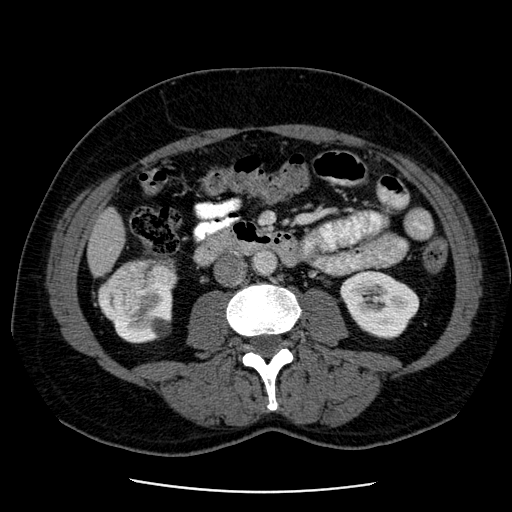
Picture 1: Contrast-enhanced CT, axial slice, soft-tissue window.
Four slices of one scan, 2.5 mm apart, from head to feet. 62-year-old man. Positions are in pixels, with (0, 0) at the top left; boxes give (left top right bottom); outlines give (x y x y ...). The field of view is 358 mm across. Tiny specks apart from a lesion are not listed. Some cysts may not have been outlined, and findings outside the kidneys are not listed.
[{"finding": "tumor in the right kidney", "details": "62 × 33 mm", "outline": "(147 258 173 260 177 279 170 289 152 295 147 306 128 318 110 319 102 313 98 303 99 287 121 264)"}, {"finding": "right kidney", "outline": "(175 285 171 322 156 315 149 321 150 327 158 339 133 343 117 336 108 319 128 319 147 306 152 295)"}, {"finding": "right renal cyst", "details": "17 × 14 mm", "outline": "(156 316 162 317 170 322 171 326 170 333 160 338 153 334 150 327 150 321 153 317)"}, {"finding": "left kidney", "details": "57 mm in long axis", "outline": "(365 271 385 273 411 288 418 298 417 310 398 336 392 338 374 336 360 328 347 309 340 292 345 279)"}]
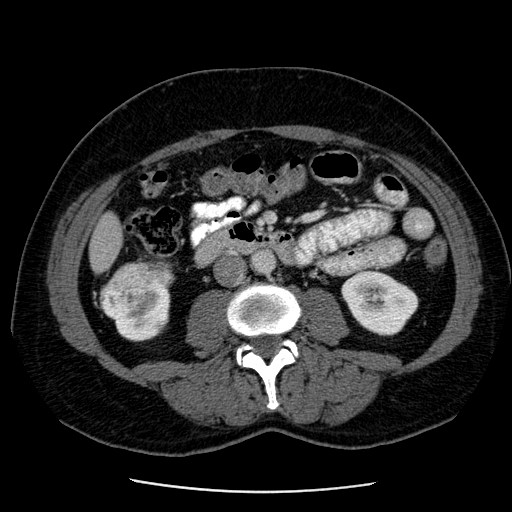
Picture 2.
[{"finding": "tumor in the right kidney", "details": "58 mm in long axis", "outline": "(130 262 166 262 170 264 174 277 173 282 170 285 154 287 148 292 144 304 138 310 119 318 107 315 102 311 99 299 101 287 120 266)"}, {"finding": "right kidney", "outline": "(170 286 170 316 166 325 161 327 161 334 149 340 132 341 118 334 113 321 104 313 119 319 144 305 148 293 154 288)"}, {"finding": "edge of the right renal cyst", "details": "4 mm in long axis", "box": "(161 326 166 331)"}, {"finding": "left kidney", "details": "55 × 42 mm", "outline": "(379 271 410 287 417 297 417 307 398 333 387 336 375 334 354 318 342 296 343 282 359 272)"}]
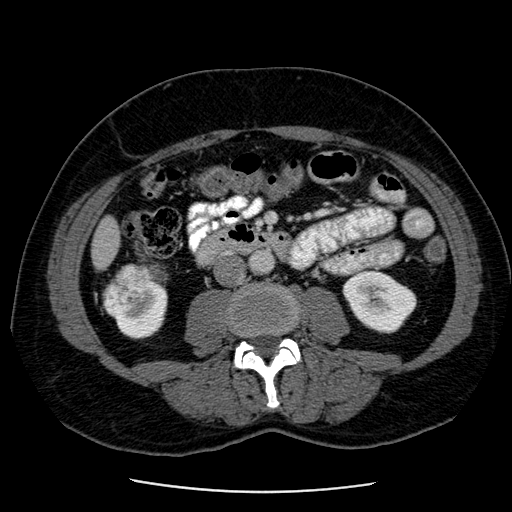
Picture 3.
[{"finding": "tumor in the right kidney", "details": "50 × 29 mm", "outline": "(133 264 162 267 166 279 161 282 155 279 148 281 142 303 134 309 114 315 105 310 102 293 122 266)"}, {"finding": "right kidney", "outline": "(156 280 163 283 167 294 162 326 154 335 141 339 123 335 112 316 106 312 115 316 135 309 143 303 148 282)"}, {"finding": "left kidney", "details": "53 mm in long axis", "outline": "(380 271 409 288 415 296 415 307 397 330 392 333 382 333 366 326 357 318 343 294 343 285 346 280 360 272)"}]
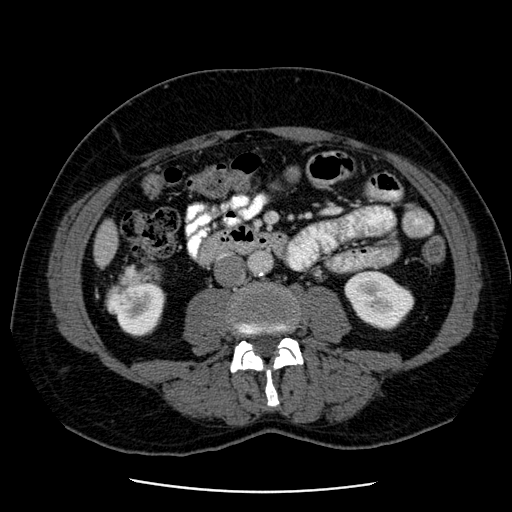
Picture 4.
[{"finding": "edge of the tumor in the right kidney", "details": "37 mm in long axis", "outline": "(131 266 141 270 144 276 141 284 138 286 139 297 133 307 123 311 114 313 108 312 105 305 106 292 108 287 117 282 120 273 125 267)"}, {"finding": "right kidney", "outline": "(143 280 156 283 162 288 165 295 160 324 151 334 135 337 124 333 115 316 109 313 123 312 133 307 139 298 139 286)"}, {"finding": "left kidney", "details": "51 × 38 mm", "outline": "(359 272 382 272 407 288 413 296 413 306 394 328 374 327 360 320 344 292 346 281)"}]
The tumor in the right kidney proved to be clear cell renal cell carcinoma.